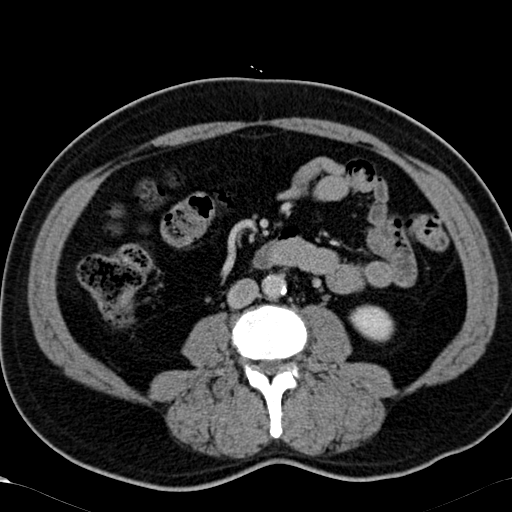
Picture 1: Contrast-enhanced CT, axial slice, soft-tissue window (W 350, L 50).
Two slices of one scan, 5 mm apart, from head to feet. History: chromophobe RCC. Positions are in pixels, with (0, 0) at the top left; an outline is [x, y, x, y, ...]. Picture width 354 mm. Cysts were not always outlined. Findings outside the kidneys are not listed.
The left kidney is seen (3.3 × 2.3 cm); outline [364, 305, 380, 307, 386, 310, 392, 319, 394, 330, 391, 336, 385, 341, 370, 340, 354, 327, 349, 319, 350, 313, 357, 307].
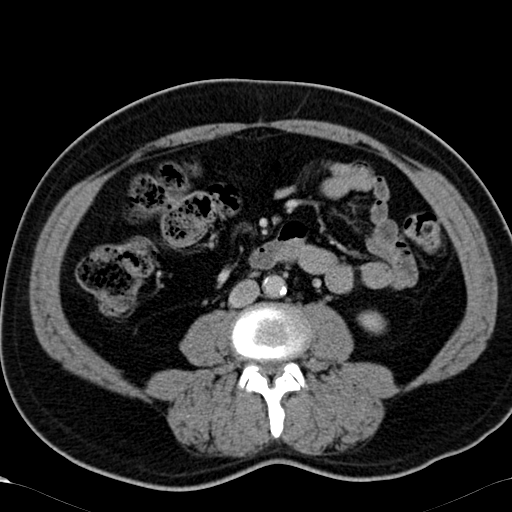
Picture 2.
The left kidney is seen (2.0 × 1.5 cm); outline [365, 311, 374, 311, 378, 312, 385, 321, 385, 325, 383, 330, 379, 333, 376, 333, 363, 328, 358, 320, 360, 313].